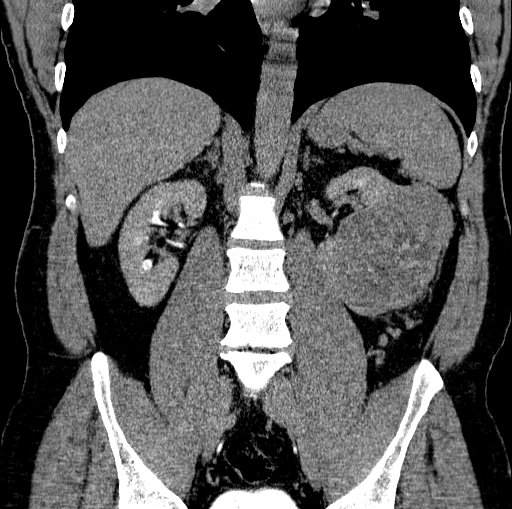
Coronal reformat of a delayed-phase CT, soft-tissue window (W 300, L 70).
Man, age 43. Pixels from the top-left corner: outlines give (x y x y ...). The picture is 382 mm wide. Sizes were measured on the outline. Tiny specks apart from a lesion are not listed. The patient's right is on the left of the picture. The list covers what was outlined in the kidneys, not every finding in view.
Right kidney: averaging 85 HU; outline (194 179 205 190 203 212 188 227 183 248 168 245 167 249 178 260 178 267 163 297 152 306 140 305 131 294 120 264 118 245 125 219 142 194 155 185). The left kidney (part 1 of 2) is seen; outline (326 234 333 234 332 238 324 243 320 253 317 253 319 245 324 241). The picture shows the left kidney (part 2 of 2), mean 80 HU; outline (356 167 369 167 395 183 388 191 373 198 366 207 359 208 354 212 350 204 343 204 333 220 332 228 323 221 322 209 329 215 335 209 324 196 324 188 332 178). The picture shows a mass in the left kidney, 11.1 × 8.1 cm, averaging 55 HU; outline (414 183 424 183 436 188 446 198 454 224 447 246 441 252 433 278 424 289 422 297 410 305 373 317 360 315 352 311 319 266 317 256 320 254 324 243 332 238 341 219 359 208 367 207 374 198 388 191 395 185 405 187).
The mass in the left kidney proved to be clear cell renal cell carcinoma.